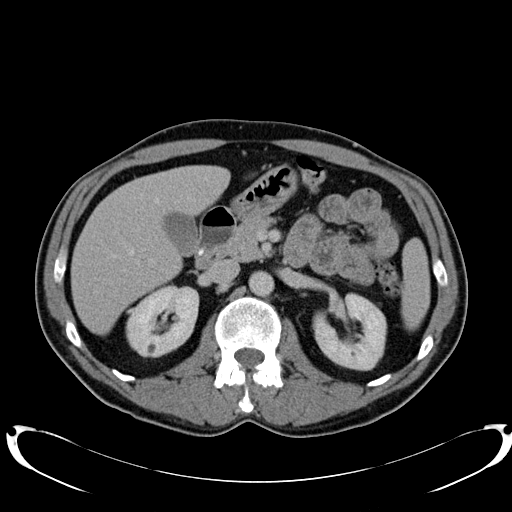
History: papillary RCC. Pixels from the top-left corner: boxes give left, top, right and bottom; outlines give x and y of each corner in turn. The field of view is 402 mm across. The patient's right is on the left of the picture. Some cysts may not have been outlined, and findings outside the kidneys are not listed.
Cyst in the right kidney: 0.8 × 0.7 cm; <box>147 343 155 352</box>. The right kidney is seen (6.9 cm in long axis); <outline>168 285 194 288 199 296 197 318 191 334 179 348 153 357 142 356 130 347 126 336 126 323 129 310 140 299</outline>. Left kidney: 6.4 × 5.5 cm; <outline>350 292 373 303 386 321 382 356 373 369 365 371 333 363 319 348 311 326 315 311 326 309 337 296 343 298</outline>.
Axial slice of a contrast-enhanced CT (venous phase), soft-tissue window.